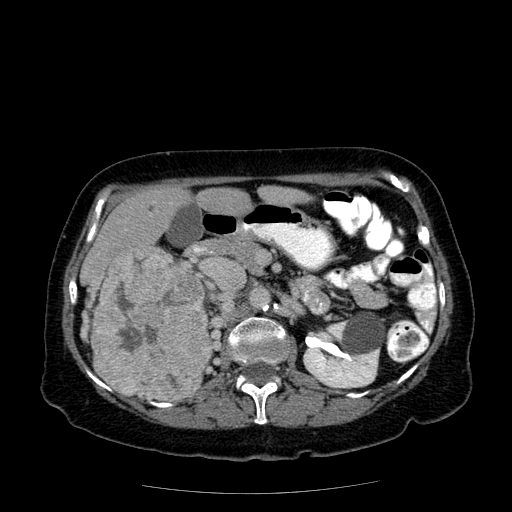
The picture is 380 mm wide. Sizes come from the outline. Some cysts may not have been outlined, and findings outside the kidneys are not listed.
A right renal mass is seen (12.0 × 9.2 cm). The picture shows the left kidney. Left renal cyst: 3.7 × 3.1 cm.
Tissue diagnosis of the right renal mass: clear cell renal cell carcinoma.
Contrast-enhanced CT (delayed phase), axial slice, soft-tissue window (W 400, L 90).